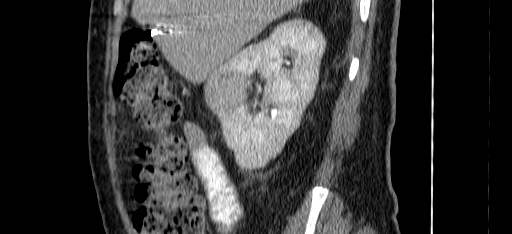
Sagittal reformat of a contrast-enhanced CT, soft-tissue window.
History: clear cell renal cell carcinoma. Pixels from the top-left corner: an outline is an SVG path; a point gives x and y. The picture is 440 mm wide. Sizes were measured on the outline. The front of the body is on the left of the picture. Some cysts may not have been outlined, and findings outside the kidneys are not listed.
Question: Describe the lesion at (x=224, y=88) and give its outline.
Answer: Edge of the mass in the right kidney, 42 × 38 mm; outline M217 68L233 70L243 75L246 81V98L234 111L215 113L206 106L204 100L203 86L210 73Z.
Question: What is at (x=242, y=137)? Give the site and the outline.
Answer: Right kidney; outline M296 17L311 21L318 26L325 39V49L320 59L318 83L313 97L305 108L298 128L286 140L275 158L262 168L244 170L237 166L233 152L224 142L221 124L216 115L234 111L247 98L248 84L243 75L219 67L244 47L264 39L279 23Z.